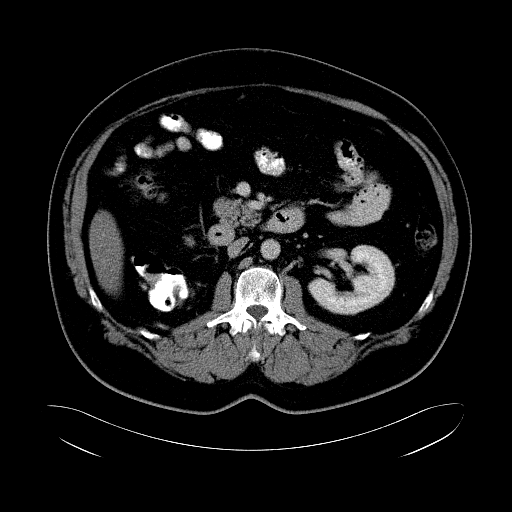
Picture 1: Axial slice of a venous-phase CT, soft-tissue window.
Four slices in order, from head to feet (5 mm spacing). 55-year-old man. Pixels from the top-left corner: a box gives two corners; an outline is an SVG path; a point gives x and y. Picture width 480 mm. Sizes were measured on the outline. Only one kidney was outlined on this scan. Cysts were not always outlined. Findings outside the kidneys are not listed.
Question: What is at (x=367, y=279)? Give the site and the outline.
Answer: Left kidney; outline M367 245L382 250L393 266L394 281L389 294L377 305L352 314L334 313L318 305L308 288L309 283L318 277L327 278L324 274L326 272L329 273L336 289L352 290L349 279L346 277L339 262L344 260L349 262L347 257L355 246Z.
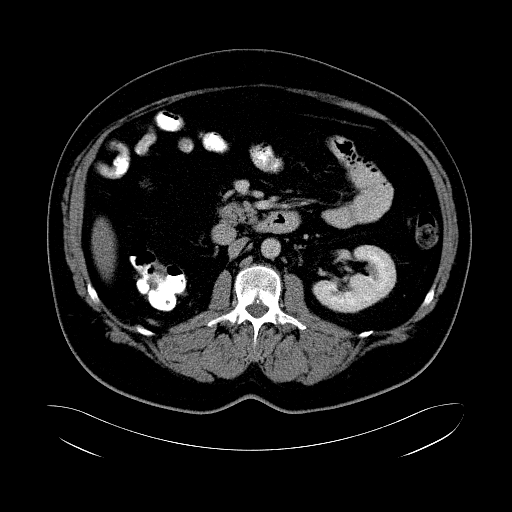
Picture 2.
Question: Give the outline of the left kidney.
Answer: Outline M358 246H377L389 254L394 264L396 280L389 293L373 304L356 312H341L323 305L313 293L314 282L329 280V274L340 279L349 272L344 266H348L354 273L367 274L366 262L349 259Z.
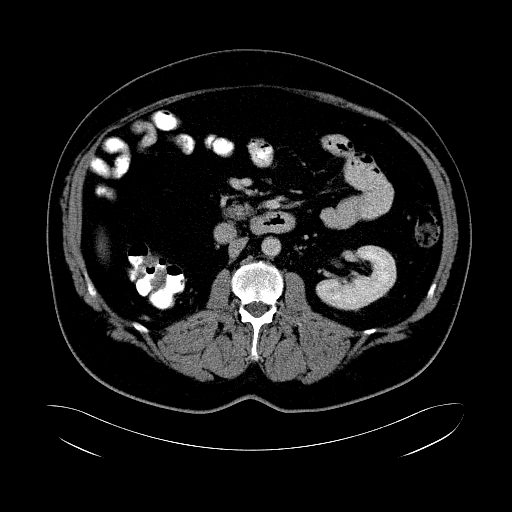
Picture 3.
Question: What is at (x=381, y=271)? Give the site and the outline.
Answer: Left kidney; outline M379 246L392 256L396 270L395 281L384 296L357 310L338 309L318 297L315 287L328 274L349 280L354 273L367 276L370 273L369 262L350 260L358 247Z.
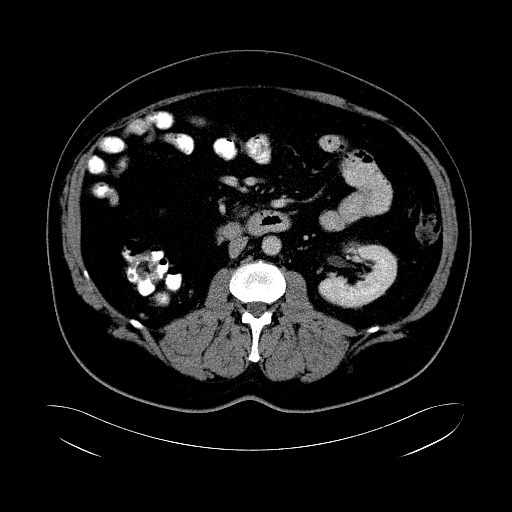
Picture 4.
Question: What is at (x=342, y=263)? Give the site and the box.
Answer: Left kidney (part 1 of 2), 7 × 4 mm; box x1=338 y1=262 x2=345 y2=265.
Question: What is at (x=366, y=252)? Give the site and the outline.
Answer: Left kidney (part 2 of 2); outline M350 242L384 246L396 257L397 269L393 283L381 296L355 308L336 305L327 301L319 294L318 285L329 273L342 276L352 284L361 278L362 274L370 271L367 263L354 261L350 257L351 254L346 252L345 247Z.